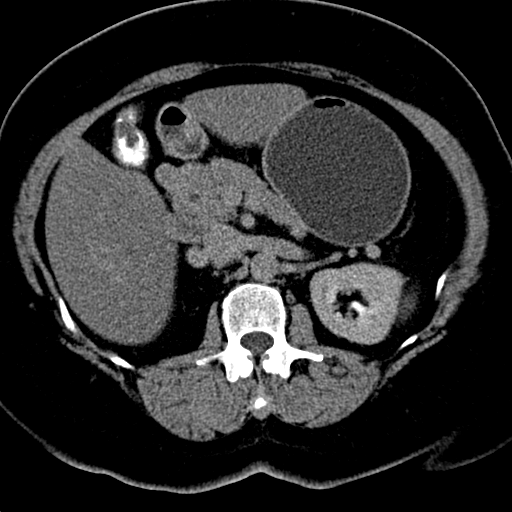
Picture 1: Contrast-enhanced CT (delayed phase), axial slice, soft-tissue window (W 300, L 70).
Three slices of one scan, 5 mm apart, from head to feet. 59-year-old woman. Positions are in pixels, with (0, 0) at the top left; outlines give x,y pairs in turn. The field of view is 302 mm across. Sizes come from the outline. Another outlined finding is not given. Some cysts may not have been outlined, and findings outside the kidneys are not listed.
The left kidney is seen (57 × 49 mm, about 95 HU); outline (365,262,382,264,401,273,404,279,396,319,387,335,375,343,359,343,337,336,324,327,310,299,309,285,314,272,321,269).
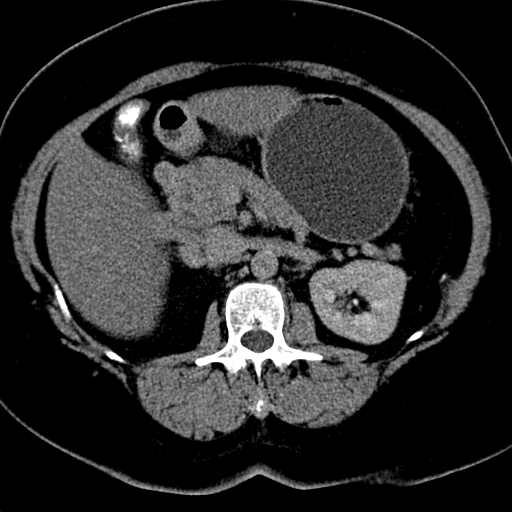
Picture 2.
The left kidney is seen (59 mm in long axis, averaging 90 HU); outline (355,259,378,259,402,268,407,277,406,288,396,327,392,333,378,343,363,343,337,335,325,326,315,312,310,298,309,282,314,272,326,267,341,267).
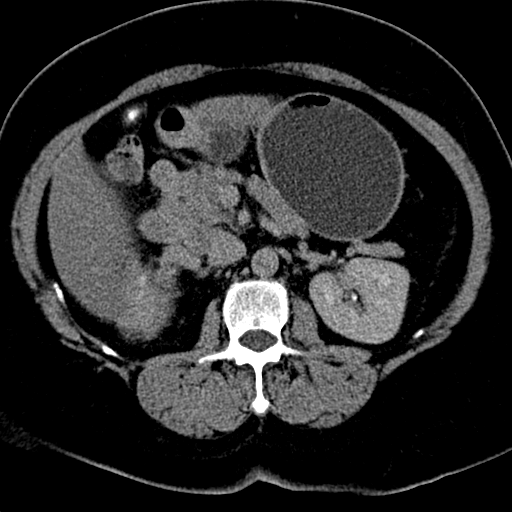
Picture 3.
The picture shows a mass in the right kidney, 50 × 30 mm, averaging 55 HU; outline (167,263,176,266,179,293,175,299,173,313,170,316,168,324,149,338,128,335,118,327,117,320,137,302,131,289,132,282,160,264). The left kidney is seen (61 × 52 mm, about 85 HU); outline (356,257,380,258,401,264,410,275,410,283,397,333,383,342,368,343,352,340,334,331,316,312,309,294,311,278,316,273,332,271).
The mass in the right kidney proved to be clear cell RCC.